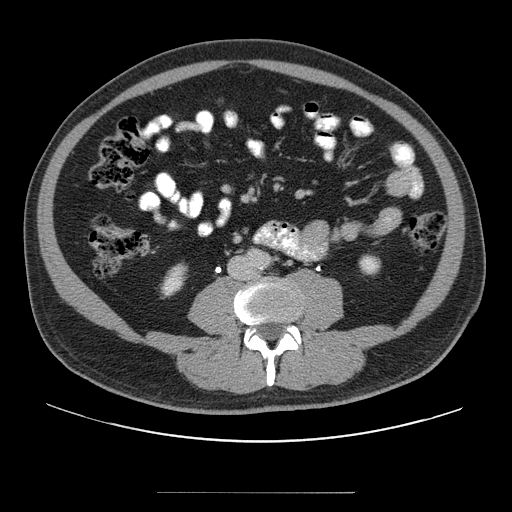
Picture 1: Contrast-enhanced CT, axial slice, soft-tissue window (W 400, L 40).
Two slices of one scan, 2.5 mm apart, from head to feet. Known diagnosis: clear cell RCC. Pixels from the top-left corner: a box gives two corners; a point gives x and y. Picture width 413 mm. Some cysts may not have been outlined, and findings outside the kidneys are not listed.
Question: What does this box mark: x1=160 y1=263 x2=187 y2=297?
Answer: Right kidney, 3.2 × 1.7 cm, mean 105 HU.
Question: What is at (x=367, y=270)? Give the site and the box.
Answer: Left kidney, 1.8 × 1.7 cm, about 115 HU; box x1=359 y1=255 x2=380 y2=274.
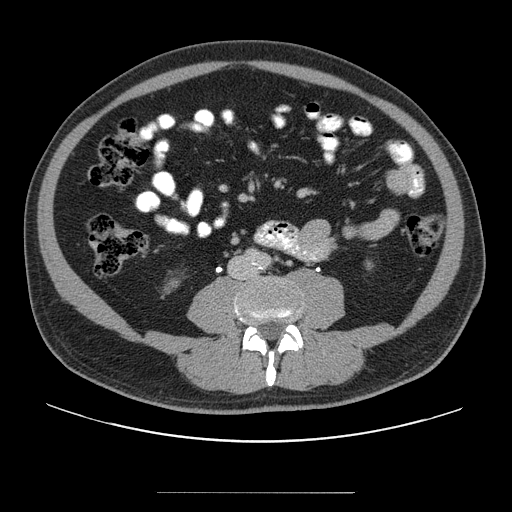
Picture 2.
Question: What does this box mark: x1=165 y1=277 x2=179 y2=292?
Answer: Right kidney, 1.5 cm in long axis, about 30 HU.
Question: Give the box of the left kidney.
Answer: Box x1=365 y1=260 x2=373 y2=270, 0.9 × 0.7 cm, averaging 30 HU.